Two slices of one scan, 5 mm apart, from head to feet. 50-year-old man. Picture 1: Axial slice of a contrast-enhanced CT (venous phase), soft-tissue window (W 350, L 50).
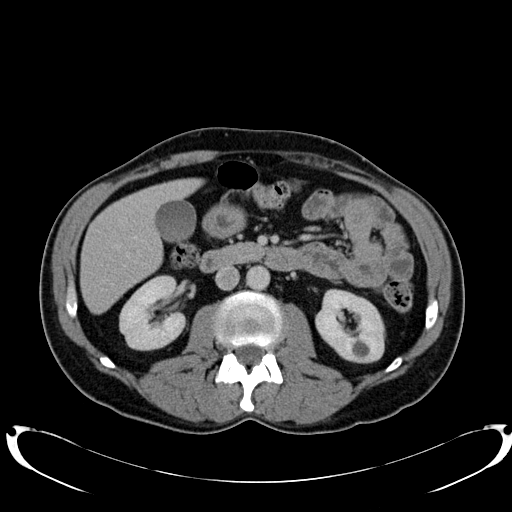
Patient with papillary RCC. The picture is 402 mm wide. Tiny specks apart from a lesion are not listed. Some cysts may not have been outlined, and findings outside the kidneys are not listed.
- Right kidney: 6.6 × 4.9 cm
- Left kidney: 6.8 cm in long axis
- Left renal cyst: 1.5 × 1.2 cm
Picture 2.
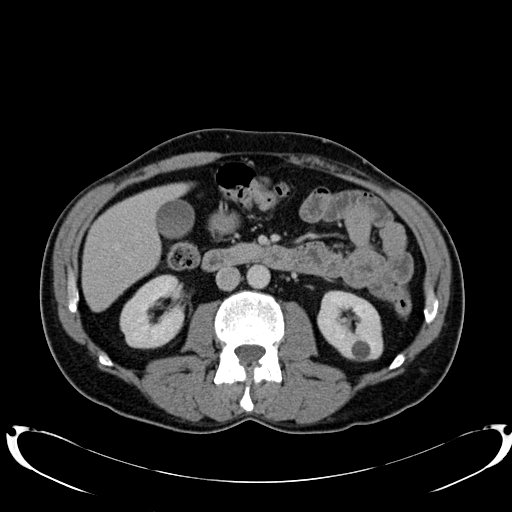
- Right kidney: 6.6 × 4.7 cm
- Left kidney: 6.6 × 4.6 cm
- Left renal cyst: 1.7 cm in long axis